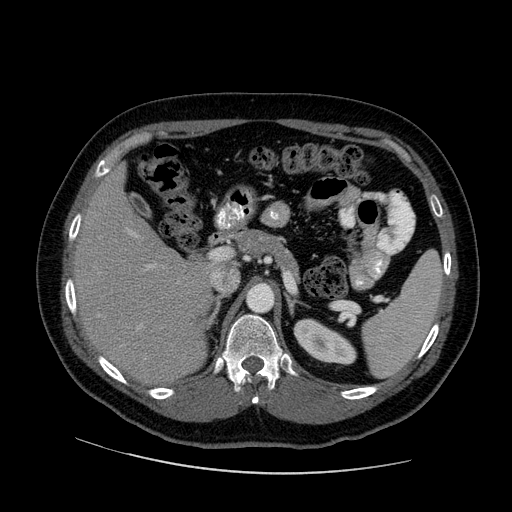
Picture 1: Contrast-enhanced CT, axial slice, soft-tissue window (W 450, L 110).
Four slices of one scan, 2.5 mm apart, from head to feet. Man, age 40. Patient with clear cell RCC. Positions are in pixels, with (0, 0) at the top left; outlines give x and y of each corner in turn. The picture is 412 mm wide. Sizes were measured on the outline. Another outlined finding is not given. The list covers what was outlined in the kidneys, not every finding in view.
FINDINGS: Left kidney: 57 mm in long axis, mean 170 HU; <outline>303 319 312 319 344 336 356 352 354 361 346 364 329 363 312 357 298 343 294 333 295 323</outline>.
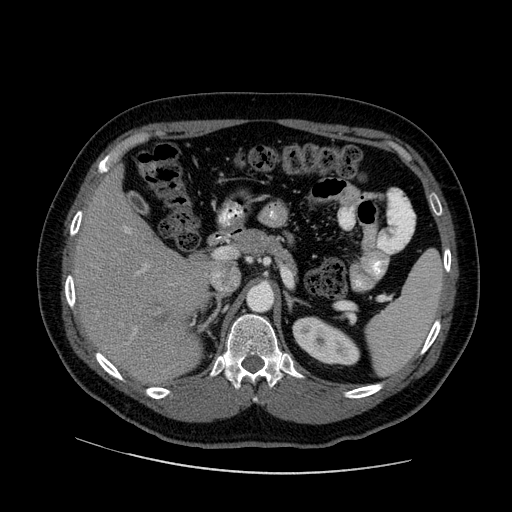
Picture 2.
FINDINGS: The left kidney is seen (60 × 30 mm, about 175 HU); <outline>313 317 349 336 358 349 358 360 344 364 324 363 313 358 296 342 293 333 294 323 301 318</outline>.
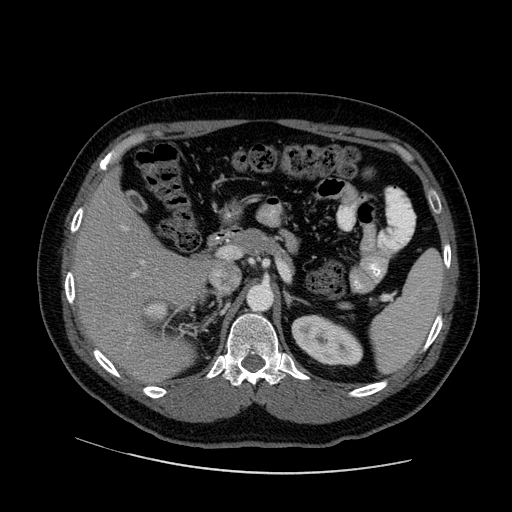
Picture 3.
FINDINGS:
1. The right kidney is seen (21 × 17 mm, about 145 HU); <outline>159 301 166 303 168 313 161 322 151 322 146 319 144 315 144 308 149 303</outline>.
2. The picture shows the left kidney, 62 mm in long axis, mean 170 HU; <outline>309 315 327 319 344 327 356 337 361 346 362 356 354 364 322 363 298 347 292 334 292 324 297 318</outline>.
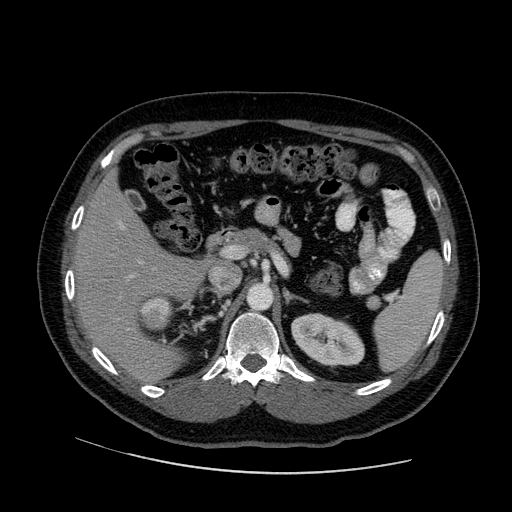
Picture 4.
FINDINGS:
1. Right kidney: 30 × 25 mm, averaging 140 HU; <outline>155 296 163 296 171 302 172 311 171 316 164 327 154 330 148 329 145 327 142 321 140 312 141 306 149 298</outline>.
2. Left kidney: 65 mm in long axis, mean 165 HU; <outline>312 313 347 323 363 343 363 358 352 364 320 363 295 343 291 324 295 318</outline>.